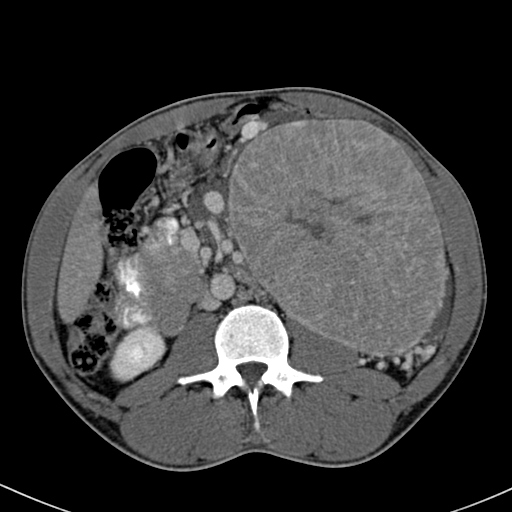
Picture 1: Axial slice of a contrast-enhanced CT, soft-tissue window (W 450, L 110).
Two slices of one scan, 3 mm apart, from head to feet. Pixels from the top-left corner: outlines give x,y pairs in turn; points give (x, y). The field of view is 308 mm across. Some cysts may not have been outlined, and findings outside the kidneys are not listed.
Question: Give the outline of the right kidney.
Answer: Outline (142,327,156,329,165,339,166,350,161,360,126,382,112,379,108,361,122,335), 40 × 26 mm, mean 205 HU.
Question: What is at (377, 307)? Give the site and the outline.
Answer: Region outlined for the tumor in the left kidney; outline (310,118,360,121,382,132,397,147,396,153,400,152,408,158,415,185,428,192,438,219,449,275,443,304,429,332,407,352,374,357,310,331,288,317,250,271,229,227,229,182,234,164,245,144,260,133,280,123).
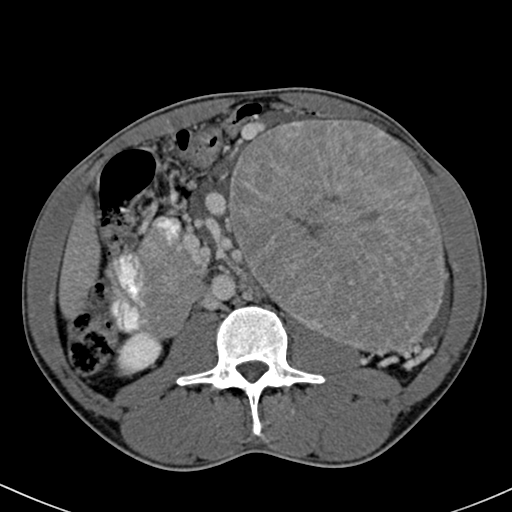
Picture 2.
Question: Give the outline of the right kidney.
Answer: Outline (146,332,161,340,162,346,161,354,150,367,129,377,117,374,115,364,117,351,123,340,128,336), 33 mm in long axis, about 190 HU.
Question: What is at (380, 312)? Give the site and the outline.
Answer: Region outlined for the tumor in the left kidney; outline (309,118,364,122,387,136,397,146,396,151,402,153,408,159,415,176,428,193,439,227,446,270,446,281,438,313,427,332,418,342,402,352,382,354,365,352,352,345,336,342,307,328,285,312,250,273,243,250,239,247,229,223,229,192,233,169,242,148,269,128).
The tumor in the left kidney proved to be chromophobe renal cell carcinoma.